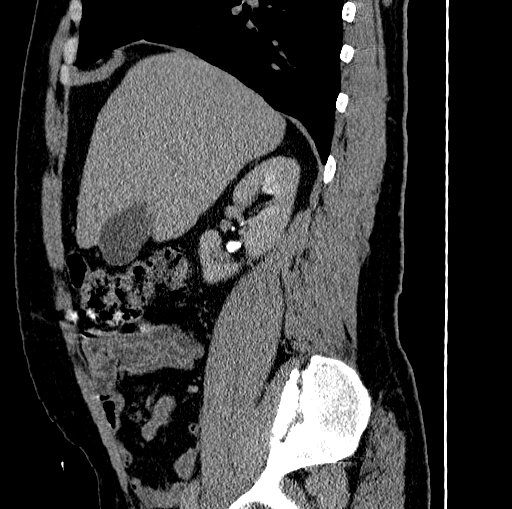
TECHNIQUE: Delayed-phase CT, sagittal reformat, soft-tissue window (W 300, L 70).
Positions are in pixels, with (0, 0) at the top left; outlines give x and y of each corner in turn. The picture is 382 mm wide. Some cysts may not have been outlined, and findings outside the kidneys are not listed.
FINDINGS: Right kidney: <outline>271 157 289 157 296 159 300 168 298 187 289 221 272 248 249 263 245 262 244 247 231 254 236 261 243 260 236 274 214 283 205 281 202 275 199 255 201 235 208 229 217 230 223 244 230 239 239 238 237 231 239 228 235 219 231 221 235 228 234 231 228 229 223 232 220 227 225 218 225 208 232 204 232 194 236 184 257 164</outline>.